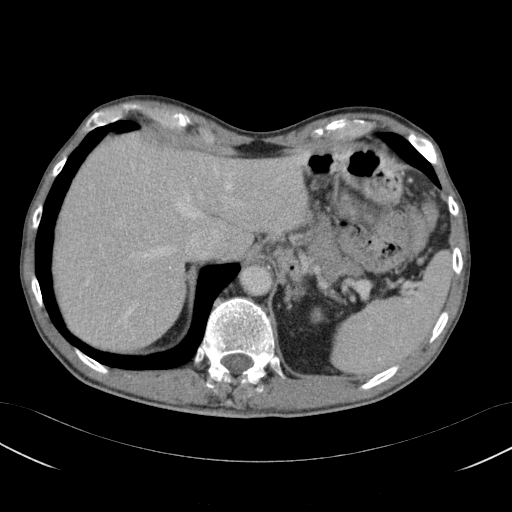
Picture 1: Contrast-enhanced CT, axial slice, soft-tissue window (W 400, L 50).
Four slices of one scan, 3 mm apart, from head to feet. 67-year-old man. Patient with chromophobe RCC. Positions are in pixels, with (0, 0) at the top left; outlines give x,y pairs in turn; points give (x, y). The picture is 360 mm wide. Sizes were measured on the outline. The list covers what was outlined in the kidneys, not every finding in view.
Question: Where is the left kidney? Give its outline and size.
Answer: Outline (314,308,319,308,321,311,323,318,321,320,314,322,311,321,310,315), 1.1 × 0.9 cm, averaging 40 HU.
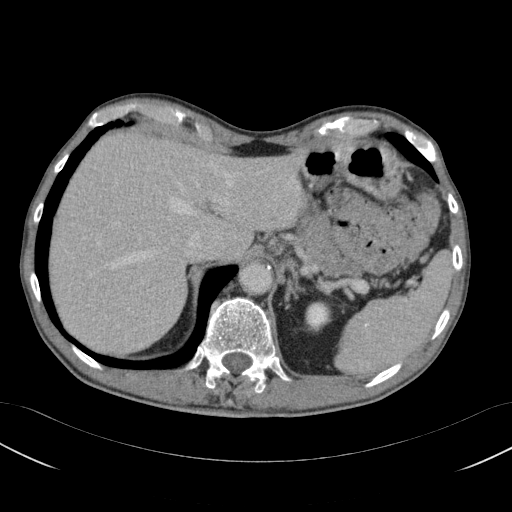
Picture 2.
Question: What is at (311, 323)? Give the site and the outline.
Answer: Left kidney, 2.3 × 2.0 cm; outline (319,301,324,302,329,306,331,310,331,320,318,331,310,331,305,323,305,311,308,304).
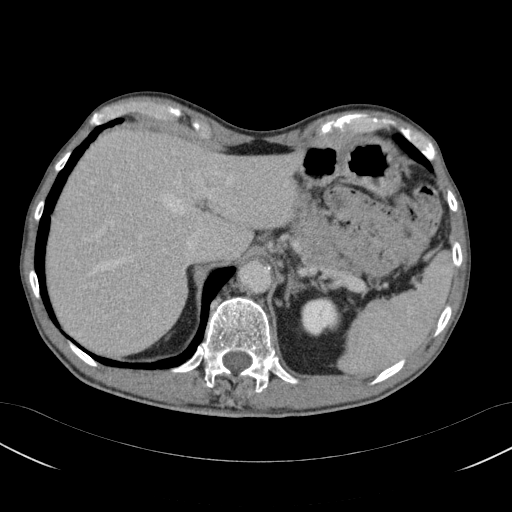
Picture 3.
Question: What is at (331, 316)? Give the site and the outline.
Answer: Left kidney, 2.9 × 2.9 cm, mean 140 HU; outline (314,299,330,299,335,303,340,316,340,321,336,329,325,330,318,335,308,334,304,331,301,321,301,310,303,304).
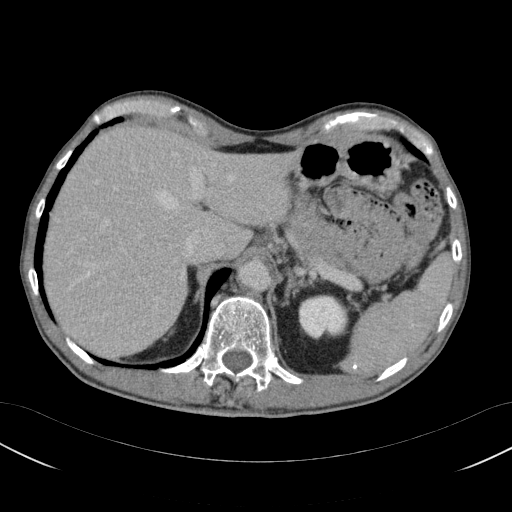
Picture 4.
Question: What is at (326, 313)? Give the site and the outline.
Answer: Left kidney, 3.8 cm in long axis, mean 145 HU; outline (324,294,332,295,347,309,348,322,346,331,337,336,324,334,319,338,315,338,303,332,299,321,299,308,301,303,311,296).